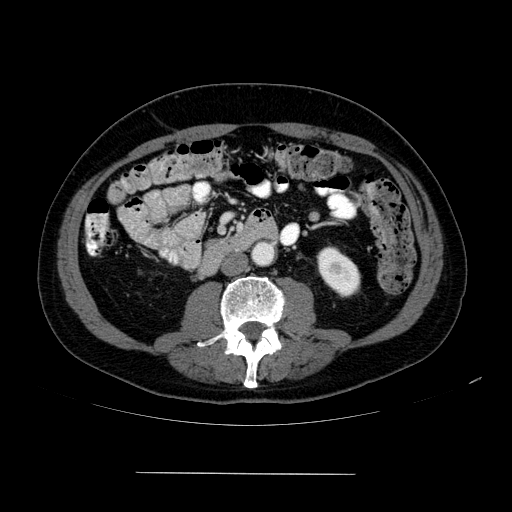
Picture 1: Contrast-enhanced CT, axial slice, soft-tissue window (W 400, L 90).
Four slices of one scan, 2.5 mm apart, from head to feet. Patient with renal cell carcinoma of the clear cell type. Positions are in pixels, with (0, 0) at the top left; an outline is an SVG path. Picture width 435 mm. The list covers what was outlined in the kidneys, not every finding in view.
- Left kidney: 4.8 × 2.9 cm, averaging 200 HU; outline M326 247H334L356 266L360 278L359 288L357 292L348 297H342L323 281L317 261V255L322 249Z
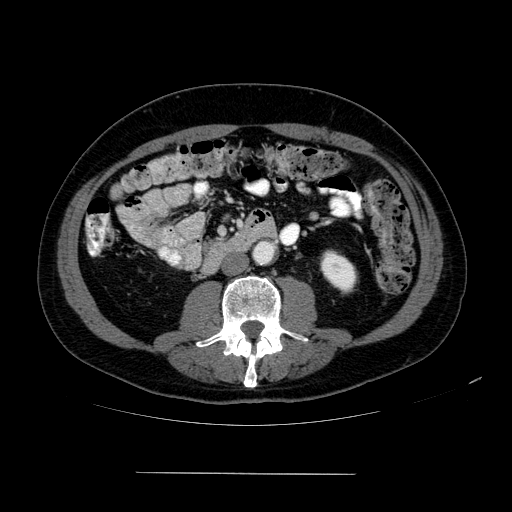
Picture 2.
- Left kidney: 4.1 × 2.6 cm, about 195 HU; outline M329 250L334 251L349 260L354 266L357 276V281L353 289L349 292L345 293L328 282L321 270V257L324 252Z
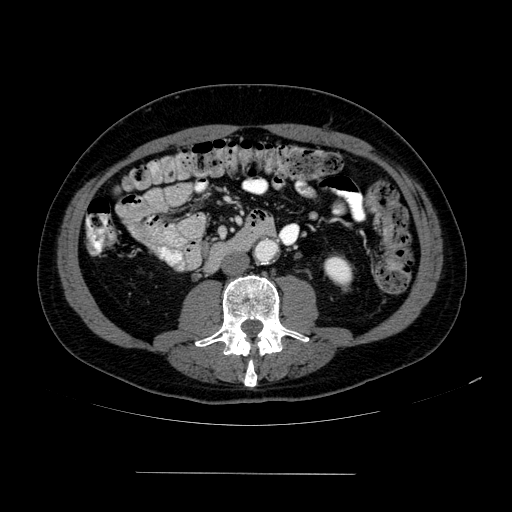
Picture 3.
- Left kidney: 3.0 × 2.1 cm, mean 190 HU; outline M338 256L348 261L352 273V279L348 285L342 286L336 284L328 277L323 266L324 261L327 257Z
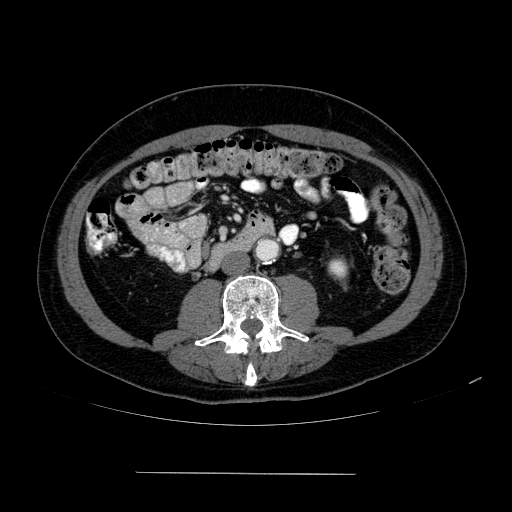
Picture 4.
- Left kidney: 2.0 × 1.6 cm, about 150 HU; outline M329 260H341L346 263L347 273L345 278H336L329 274Z